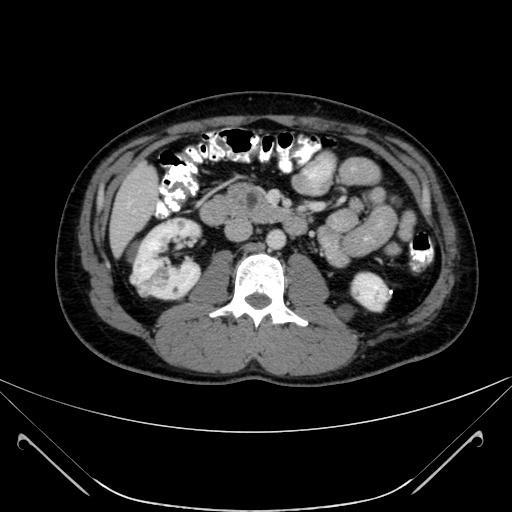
Axial slice of a contrast-enhanced CT (venous phase), soft-tissue window.
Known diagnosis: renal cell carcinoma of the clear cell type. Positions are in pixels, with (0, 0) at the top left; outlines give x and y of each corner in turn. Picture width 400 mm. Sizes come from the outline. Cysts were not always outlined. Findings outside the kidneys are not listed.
| Finding | Details | Position |
|---|---|---|
| Right kidney | 7.0 cm in long axis | <outline>176 217 190 219 201 226 201 237 192 247 181 249 181 253 177 256 172 252 174 245 171 242 167 254 176 266 180 264 184 254 192 256 201 271 196 284 180 299 159 299 151 296 153 286 144 280 133 285 130 277 139 240 164 221</outline> |
| Left kidney | 3.5 cm in long axis | <outline>368 272 379 276 392 290 390 299 381 311 378 312 369 310 350 295 350 284 357 273</outline> |